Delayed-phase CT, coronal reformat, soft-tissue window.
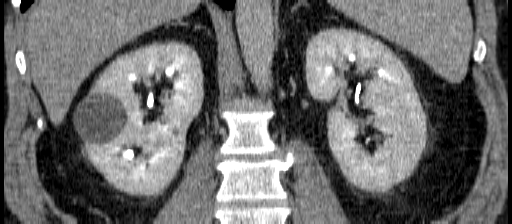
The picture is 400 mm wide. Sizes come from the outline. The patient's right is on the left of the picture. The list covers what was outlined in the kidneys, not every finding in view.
The picture shows a cyst in the middle part of the right kidney, 44 × 42 mm. The right kidney is seen (127 mm in long axis). Left kidney: 137 × 80 mm.